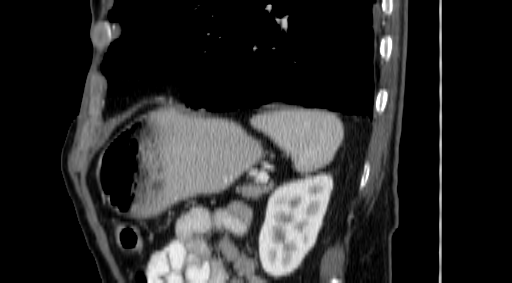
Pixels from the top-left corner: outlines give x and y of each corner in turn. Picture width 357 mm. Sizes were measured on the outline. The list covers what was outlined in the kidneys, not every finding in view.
FINDINGS: The left kidney is seen (8.2 × 4.2 cm, averaging 225 HU); <outline>327 172 332 179 332 189 315 242 294 271 287 275 270 274 262 267 258 249 258 237 270 194 276 187 292 179</outline>.
Contrast-enhanced CT, sagittal reformat, soft-tissue window (W 450, L 110).